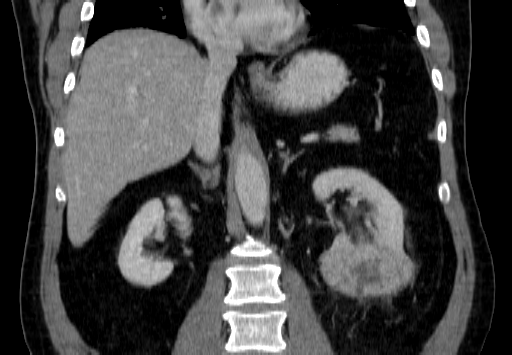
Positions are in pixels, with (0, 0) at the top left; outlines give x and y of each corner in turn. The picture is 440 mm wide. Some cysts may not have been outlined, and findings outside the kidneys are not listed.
FINDINGS:
1. The right kidney is seen; <outline>168 195 177 195 191 219 191 232 183 240 167 221 162 240 148 242 143 248 146 253 170 259 173 263 171 272 163 281 150 287 132 284 124 278 117 262 120 242 128 224 145 201 152 198 164 201</outline>.
2. Left kidney: 9.8 × 6.9 cm; <outline>338 166 351 166 363 169 379 181 403 207 402 249 361 238 355 243 334 243 331 246 338 231 328 222 325 207 314 197 312 182 316 175</outline>.
3. A tumor in the left kidney is seen (8.4 cm in long axis); <outline>361 239 404 251 416 266 412 284 387 301 375 296 363 302 354 296 344 296 326 284 319 269 319 257 335 244 354 244</outline>.
IMPRESSION: Tissue diagnosis of the tumor in the left kidney: clear cell RCC.
Contrast-enhanced CT (venous phase), coronal reformat, soft-tissue window (W 400, L 90).